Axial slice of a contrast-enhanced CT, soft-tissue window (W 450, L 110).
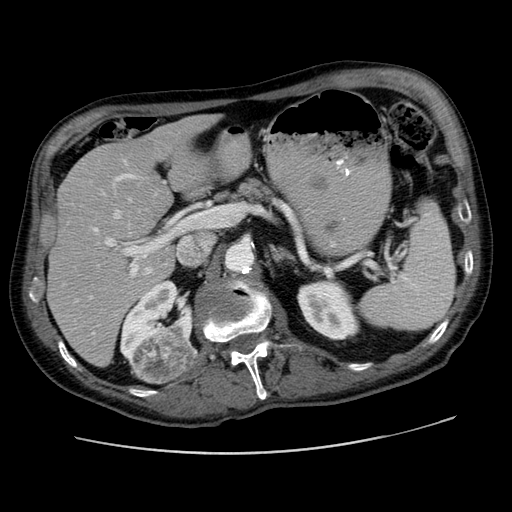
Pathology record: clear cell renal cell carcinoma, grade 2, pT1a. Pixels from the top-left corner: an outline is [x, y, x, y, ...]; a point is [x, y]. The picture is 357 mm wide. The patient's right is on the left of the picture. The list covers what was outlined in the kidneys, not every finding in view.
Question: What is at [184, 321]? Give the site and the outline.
Answer: Right kidney; outline [162, 282, 172, 282, 190, 307, 189, 341, 173, 329, 158, 327, 134, 340, 128, 360, 119, 348, 126, 316, 147, 291].
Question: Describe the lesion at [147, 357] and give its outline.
Answer: Right renal mass, 48 × 38 mm, about 130 HU; outline [169, 328, 182, 333, 195, 348, 194, 365, 178, 378, 160, 384, 147, 383, 134, 377, 129, 359, 134, 341, 149, 331].
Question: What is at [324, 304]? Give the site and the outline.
Answer: Left kidney, 50 × 36 mm, averaging 215 HU; outline [316, 282, 342, 285, 350, 297, 358, 323, 357, 332, 343, 339, 332, 339, 314, 329, 304, 319, 299, 306, 299, 288].